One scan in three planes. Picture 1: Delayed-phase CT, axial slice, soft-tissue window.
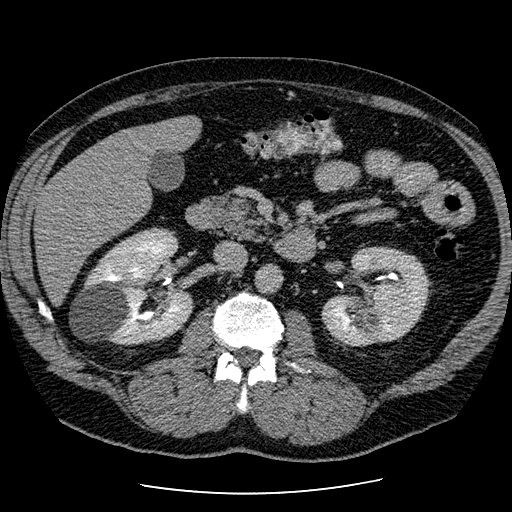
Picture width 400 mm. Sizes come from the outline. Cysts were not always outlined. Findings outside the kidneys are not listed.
FINDINGS:
1. The picture shows a right renal cyst, 53 × 42 mm.
2. Right kidney.
3. Mass in the middle part of the left kidney: 25 × 22 mm.
4. The picture shows the outer part of the left renal cyst, 6 mm in long axis.
5. Left kidney: 91 × 74 mm.
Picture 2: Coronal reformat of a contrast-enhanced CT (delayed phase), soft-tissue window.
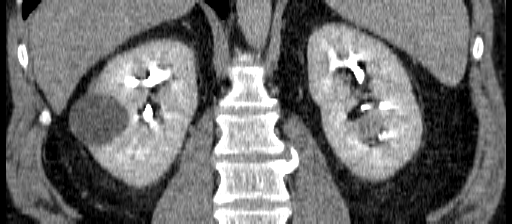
FINDINGS:
1. The picture shows a right renal cyst, 48 × 45 mm.
2. The right kidney is seen (122 mm in long axis).
3. Left kidney: 132 mm in long axis.
4. The picture shows a mass in the middle part of the left kidney, 20 mm in long axis.
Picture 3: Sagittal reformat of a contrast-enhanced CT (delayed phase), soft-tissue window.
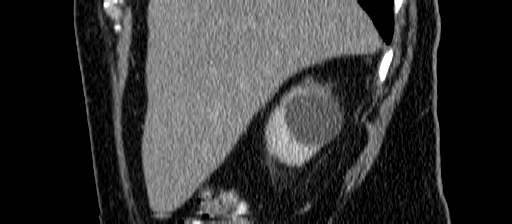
FINDINGS:
1. Right kidney.
2. A right renal cyst is seen (48 × 47 mm).
In three dimensions the right renal cyst is 53 × 42 × 45 mm (long axis, short axis, height), with a volume near 51 mL.
IMPRESSION: The mass in the middle part of the left kidney proved to be renal cell carcinoma of the clear cell type.